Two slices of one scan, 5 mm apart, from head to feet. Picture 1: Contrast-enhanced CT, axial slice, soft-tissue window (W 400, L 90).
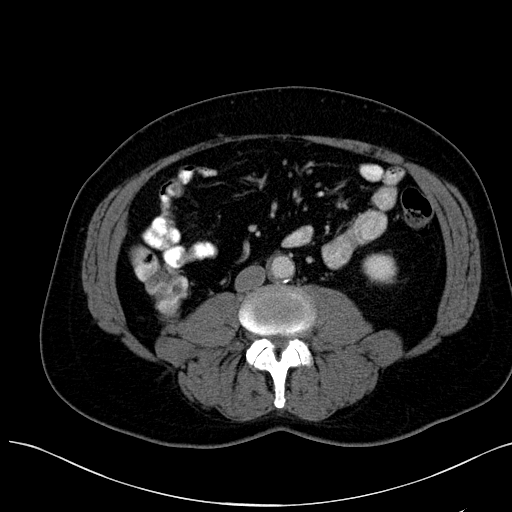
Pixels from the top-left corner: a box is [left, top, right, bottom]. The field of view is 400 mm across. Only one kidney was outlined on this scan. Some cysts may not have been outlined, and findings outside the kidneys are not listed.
Left kidney: 31 × 26 mm; box [362, 252, 397, 284].
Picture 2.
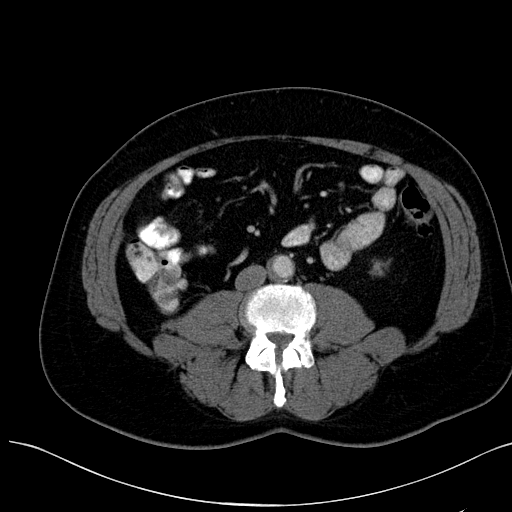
Left kidney: 14 mm in long axis; box [372, 260, 387, 275].